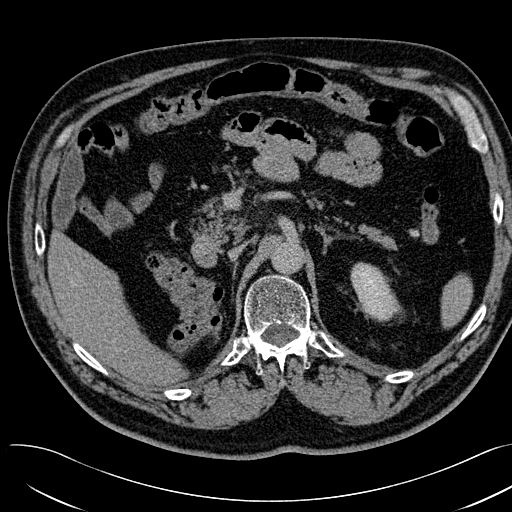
Picture 1: Contrast-enhanced CT (delayed phase), axial slice, soft-tissue window (W 350, L 50).
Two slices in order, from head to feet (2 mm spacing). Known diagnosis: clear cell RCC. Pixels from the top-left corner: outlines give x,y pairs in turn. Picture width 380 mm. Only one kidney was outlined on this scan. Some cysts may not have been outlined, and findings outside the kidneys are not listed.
- Left kidney: 51 mm in long axis, mean 105 HU; outline (366,263,381,270,402,308,402,314,382,321,362,311,351,281,354,264)
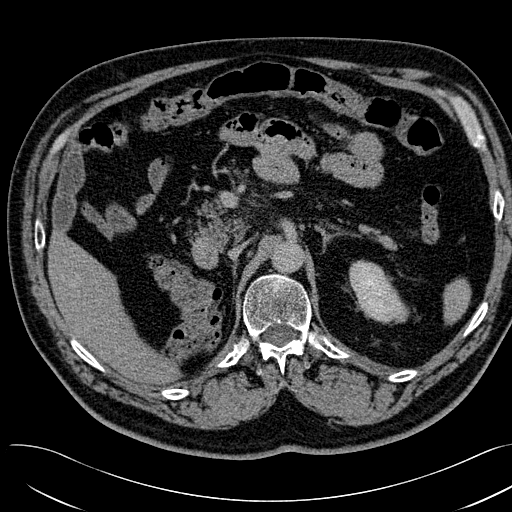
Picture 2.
- Left kidney: 58 × 31 mm, about 105 HU; outline (363,260,382,267,408,307,409,314,405,321,383,322,366,316,359,307,350,285,349,270,352,263)